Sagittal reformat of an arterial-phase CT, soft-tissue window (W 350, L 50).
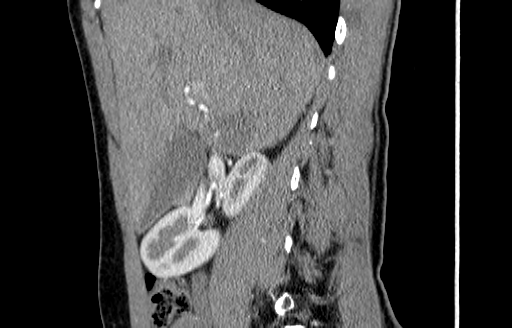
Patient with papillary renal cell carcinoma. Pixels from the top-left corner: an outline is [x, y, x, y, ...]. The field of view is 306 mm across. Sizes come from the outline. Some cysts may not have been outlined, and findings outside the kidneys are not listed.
- Right kidney: outline [247, 153, 265, 155, 269, 161, 269, 170, 245, 208, 230, 220, 221, 213, 214, 213, 213, 226, 220, 228, 222, 234, 215, 254, 205, 264, 179, 277, 159, 279, 152, 275, 140, 257, 140, 243, 144, 234, 171, 209, 200, 201, 210, 193, 237, 159]